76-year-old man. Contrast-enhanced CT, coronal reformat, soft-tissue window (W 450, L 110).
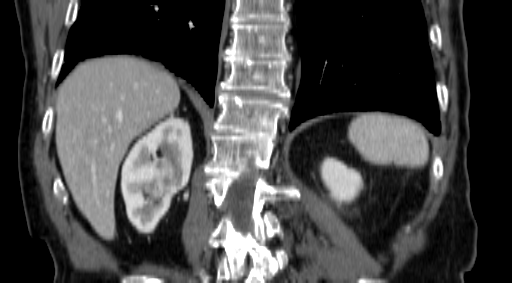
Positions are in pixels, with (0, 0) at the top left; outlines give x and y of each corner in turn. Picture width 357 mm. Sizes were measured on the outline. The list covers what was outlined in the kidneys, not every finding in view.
FINDINGS:
1. The picture shows the right kidney, <outline>167 118 183 118 189 125 193 148 188 181 175 194 164 217 153 231 140 232 131 224 126 214 120 191 122 165 135 140</outline>.
2. A tumor in the middle part of the right kidney is seen (29 mm in long axis); <outline>159 158 169 158 180 165 182 173 181 184 176 188 170 189 166 192 149 192 145 189 144 183 148 177 144 167 145 165</outline>.
3. Left kidney: 35 mm in long axis; <outline>326 158 336 158 359 173 361 185 353 199 333 199 322 178 320 166</outline>.
IMPRESSION: Tissue diagnosis of the tumor in the middle part of the right kidney: clear cell RCC.